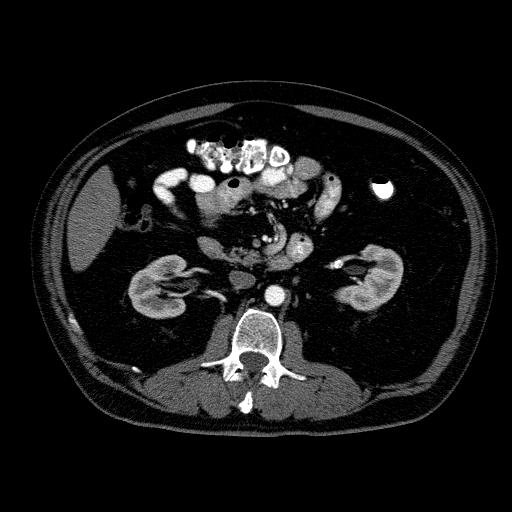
Picture 1: Axial slice of a contrast-enhanced CT, soft-tissue window (W 400, L 90).
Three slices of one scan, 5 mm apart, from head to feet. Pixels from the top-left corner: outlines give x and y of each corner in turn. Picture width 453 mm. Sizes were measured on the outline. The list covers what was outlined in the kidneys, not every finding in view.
The right kidney is seen (63 × 54 mm); <outline>173 254 185 259 186 265 183 274 169 274 158 285 161 290 159 298 166 299 173 293 182 294 185 304 183 313 172 317 153 318 133 308 128 289 132 277 138 270 167 255</outline>. The picture shows the left kidney, mean 115 HU; <outline>371 244 397 253 402 261 402 275 399 286 389 300 366 311 340 302 335 294 342 287 363 280 374 266 374 261 362 258 361 253</outline>.
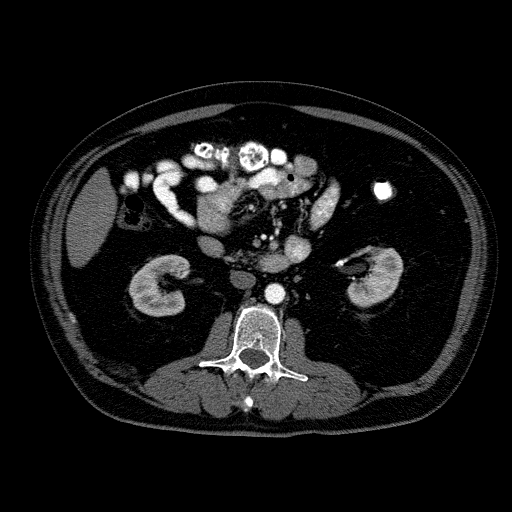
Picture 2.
The right kidney is seen (63 × 52 mm, averaging 110 HU); <outline>173 254 187 259 189 270 185 277 178 278 166 272 157 283 162 292 181 291 184 306 180 312 155 316 135 308 129 288 137 270 151 259</outline>. Left kidney: 61 × 40 mm, mean 120 HU; <outline>369 246 393 248 402 260 402 271 391 295 366 307 352 303 348 297 348 286 351 282 359 281 369 274 374 263 369 253 364 251 364 248</outline>.
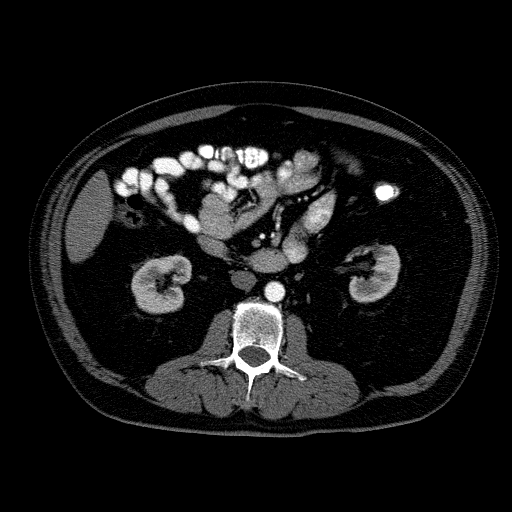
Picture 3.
The right kidney is seen (61 × 51 mm); <outline>176 254 189 260 191 265 190 278 179 285 183 296 181 308 164 313 150 313 137 307 131 290 131 281 133 274 142 264 150 259</outline>. Left kidney: <outline>381 246 392 246 397 251 400 263 395 286 386 295 372 302 358 302 353 299 349 292 349 284 353 277 362 277 365 280 374 272 372 268 378 248</outline>.